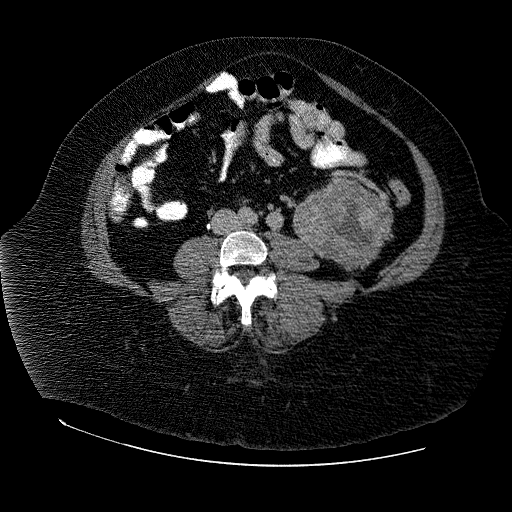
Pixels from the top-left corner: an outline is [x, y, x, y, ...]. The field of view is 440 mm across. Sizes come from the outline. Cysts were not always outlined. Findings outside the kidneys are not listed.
FINDINGS: Mass in the left kidney: 87 × 81 mm; outline [336, 177, 356, 179, 378, 196, 392, 215, 391, 236, 381, 246, 377, 257, 363, 268, 347, 270, 331, 258, 320, 257, 301, 241, 292, 226, 294, 211, 299, 203].
IMPRESSION: Tissue diagnosis of the mass in the left kidney: clear cell RCC.
Axial slice of a delayed-phase CT, soft-tissue window.